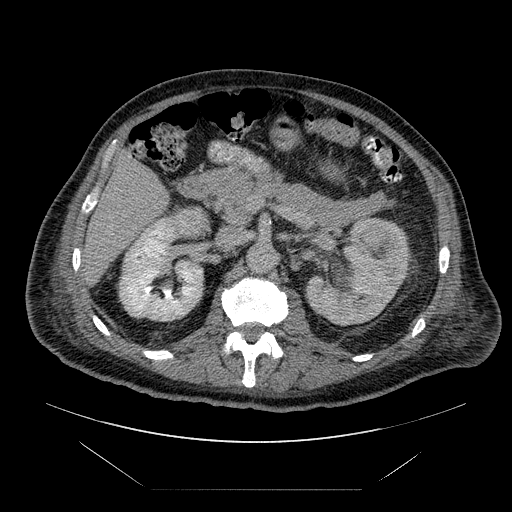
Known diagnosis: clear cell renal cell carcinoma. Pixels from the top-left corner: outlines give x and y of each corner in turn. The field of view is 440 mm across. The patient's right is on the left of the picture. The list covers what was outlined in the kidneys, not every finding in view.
The picture shows the right kidney, 9.1 cm in long axis; <outline>164 217 177 239 174 243 189 244 202 264 204 279 202 298 182 318 171 321 134 318 124 310 118 296 117 286 122 260 126 250 141 231</outline>. The picture shows the edge of the mass in the right kidney, 4.1 cm in long axis; <outline>189 205 198 205 207 211 209 216 209 234 196 239 176 238 165 218 175 211</outline>. The picture shows the outer part of the cyst in the left kidney, 1.7 cm in long axis; <outline>343 276 346 277 349 282 350 287 350 291 340 291 334 283 334 280 336 278</outline>. Left kidney: 10.4 cm in long axis, mean 90 HU; <outline>376 217 396 223 405 232 407 237 408 269 406 277 387 306 373 318 349 325 334 324 315 313 306 299 306 285 312 276 323 276 340 292 350 290 346 277 335 278 333 265 337 261 344 265 346 263 341 251 354 223 361 219</outline>.
Axial slice of a contrast-enhanced CT, soft-tissue window (W 360, L 60).